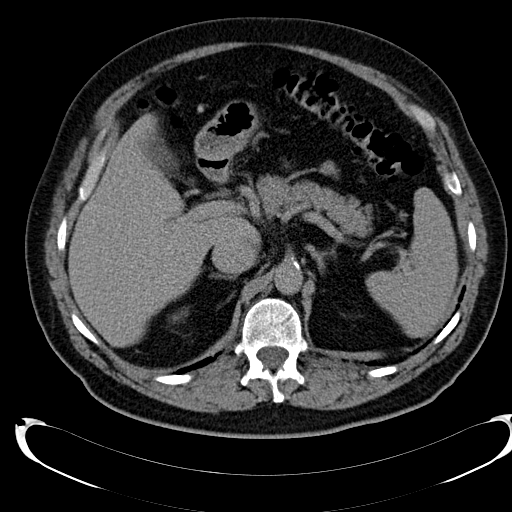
Picture 1: Axial slice of a delayed-phase CT, soft-tissue window.
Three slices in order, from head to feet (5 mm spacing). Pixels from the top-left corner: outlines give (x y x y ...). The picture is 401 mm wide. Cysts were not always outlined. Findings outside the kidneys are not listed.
- Right kidney: outline (185 309 187 309 187 315 183 315 179 320 173 322 171 317 172 314 179 312)
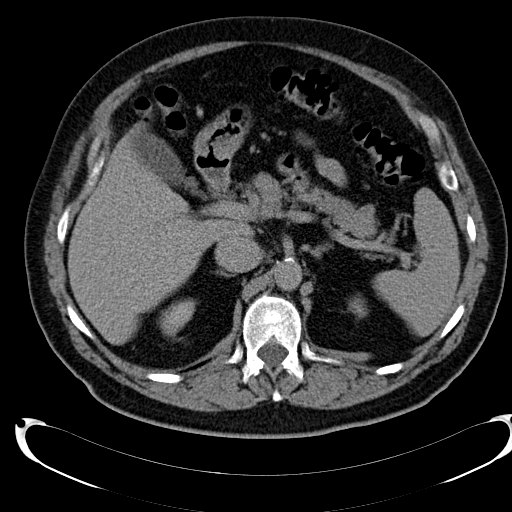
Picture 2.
- Right kidney: 3.7 cm in long axis; outline (188 298 195 300 196 303 191 319 173 337 163 335 157 322 161 310 167 308 175 301)
- Left kidney: 1.9 cm in long axis; outline (358 294 360 294 361 298 365 301 368 310 366 316 359 318 348 308 349 301 351 298)
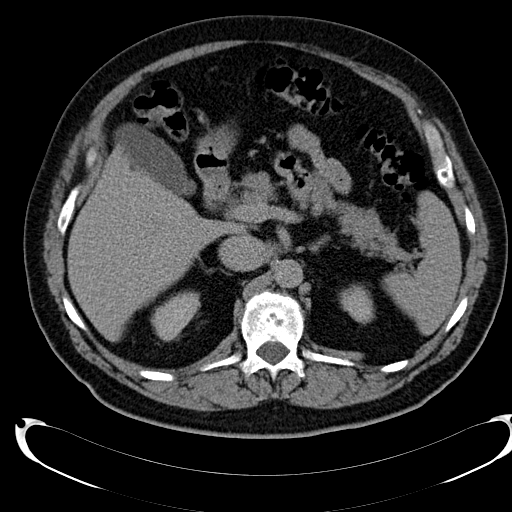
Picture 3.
- Right kidney: 4.7 × 2.8 cm; outline (192 291 198 293 200 305 179 335 168 341 160 339 150 321 154 308 179 292)
- Left kidney: 3.4 cm in long axis; outline (351 284 362 285 370 293 374 316 371 321 365 324 352 319 340 303 339 293)